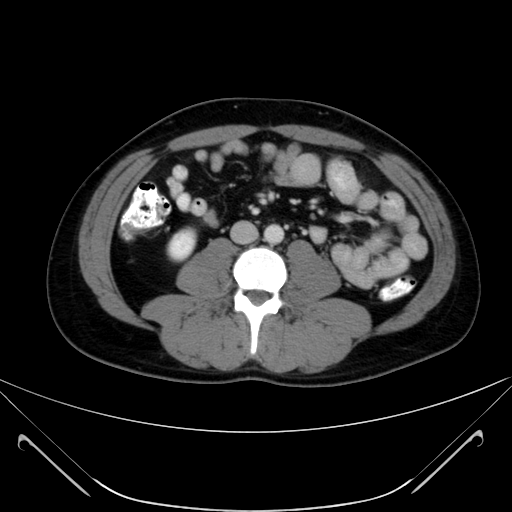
Picture 1: Axial slice of a contrast-enhanced CT (venous phase), soft-tissue window (W 360, L 60).
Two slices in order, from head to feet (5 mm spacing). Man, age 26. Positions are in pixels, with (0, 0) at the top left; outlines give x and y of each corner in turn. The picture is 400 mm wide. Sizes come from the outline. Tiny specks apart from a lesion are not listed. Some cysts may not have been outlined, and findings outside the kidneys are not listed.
- Right kidney: 3.2 × 2.1 cm; <outline>186 226 195 228 197 232 197 240 194 250 191 255 181 262 170 261 165 251 166 245 171 236 178 229</outline>
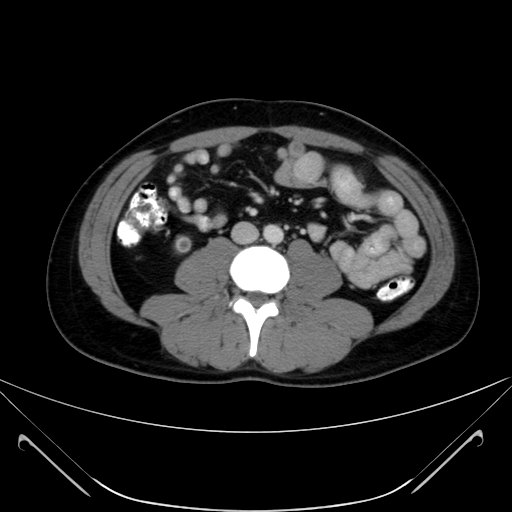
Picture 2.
- Right kidney: <outline>182 235 189 237 190 240 186 237 181 239 178 245 178 249 181 252 185 252 178 252 176 251 174 245 177 237</outline>